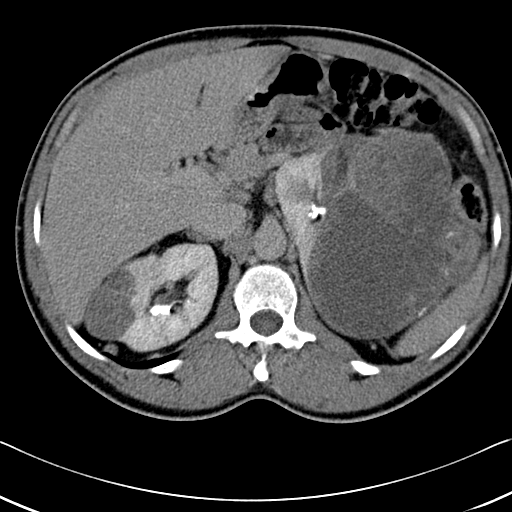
Axial slice of a delayed-phase CT, soft-tissue window.
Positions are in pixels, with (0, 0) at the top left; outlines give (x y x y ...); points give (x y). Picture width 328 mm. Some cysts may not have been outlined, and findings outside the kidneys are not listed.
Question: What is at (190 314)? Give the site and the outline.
Answer: Right kidney, 85 mm in long axis; outline (181 243 204 243 210 246 217 262 218 282 211 308 204 321 180 340 156 350 133 350 118 341 135 323 142 306 136 277 129 270 120 267 138 257 159 254).
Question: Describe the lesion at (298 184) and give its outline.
Answer: Mass in the left kidney (part 1 of 2), 22 × 19 mm; outline (290 177 308 178 313 180 315 184 314 198 309 203 297 203 284 197 284 190).
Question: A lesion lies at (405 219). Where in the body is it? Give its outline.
Answer: Mass in the left kidney (part 2 of 2), 141 × 112 mm; outline (387 128 431 133 446 152 451 168 453 185 459 191 460 203 466 218 480 236 481 246 477 258 464 280 448 288 432 307 395 333 369 340 342 334 331 328 317 311 305 285 302 267 310 251 312 232 327 211 325 188 321 179 321 157 316 152 324 147 336 145 344 137 356 135 370 137).
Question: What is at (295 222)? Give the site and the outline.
Answer: Left kidney; outline (314 152 320 158 320 180 324 189 326 210 321 218 319 215 316 218 319 220 311 232 309 251 302 266 300 253 288 231 277 197 276 174 290 158).
Pathology of the mass in the left kidney: papillary RCC.